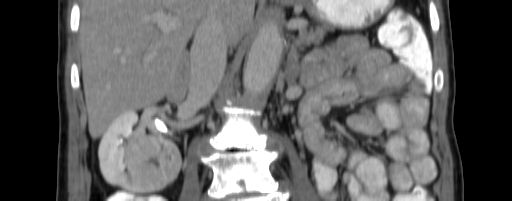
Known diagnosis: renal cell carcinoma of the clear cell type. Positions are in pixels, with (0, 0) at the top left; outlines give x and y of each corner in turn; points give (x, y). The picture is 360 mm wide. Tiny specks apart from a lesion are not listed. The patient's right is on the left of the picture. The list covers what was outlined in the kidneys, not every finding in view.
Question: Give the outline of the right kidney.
Answer: <outline>136 111 139 115 145 113 169 137 158 132 136 134 124 145 122 163 127 183 137 191 111 185 103 179 97 153 99 141 109 124 120 113</outline>.
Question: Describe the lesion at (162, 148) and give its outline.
Answer: Tumor in the right kidney, 4.4 × 4.3 cm; <outline>159 133 171 139 177 146 181 159 181 168 172 183 163 189 139 191 128 183 123 163 123 148 135 135</outline>.
Coronal reformat of a contrast-enhanced CT, soft-tissue window (W 450, L 110).